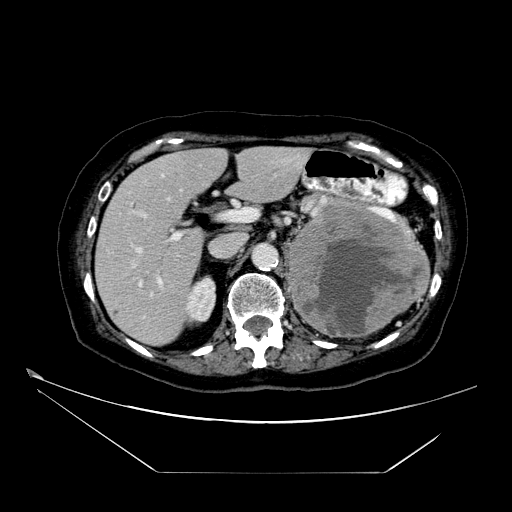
Axial slice of a contrast-enhanced CT, soft-tissue window (W 300, L 70).
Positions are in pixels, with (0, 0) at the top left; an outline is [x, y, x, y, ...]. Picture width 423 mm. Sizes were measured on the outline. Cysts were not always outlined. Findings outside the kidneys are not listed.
The picture shows the right kidney, 4.2 cm in long axis, about 150 HU; outline [209, 276, 215, 285, 216, 296, 214, 306, 208, 319, 199, 323, 191, 323, 188, 320, 186, 304, 192, 286, 195, 281, 202, 277]. Region outlined for the tumor in the left kidney: outline [331, 198, 358, 202, 370, 207, 379, 220, 381, 241, 391, 263, 406, 273, 413, 268, 418, 268, 419, 271, 417, 288, 408, 309, 393, 317, 383, 328, 362, 337, 330, 337, 313, 329, 301, 320, 294, 310, 287, 290, 286, 278, 289, 269, 286, 255, 291, 242, 311, 218, 315, 208].
The tumor in the left kidney proved to be renal cell carcinoma of the clear cell type.